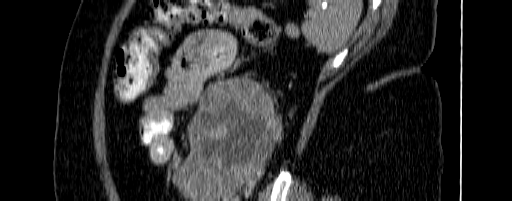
Delayed-phase CT, sagittal reformat, soft-tissue window.
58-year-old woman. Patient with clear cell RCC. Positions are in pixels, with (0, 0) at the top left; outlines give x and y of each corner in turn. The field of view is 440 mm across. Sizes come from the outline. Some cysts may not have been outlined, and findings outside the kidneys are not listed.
- Part of the mass in the left kidney at the edge of the picture: <outline>235 76 248 76 263 85 274 100 281 120 281 138 275 143 270 159 258 180 246 184 229 200 189 200 182 194 172 179 173 169 188 156 190 150 187 128 196 113 202 93 210 82 231 79</outline>